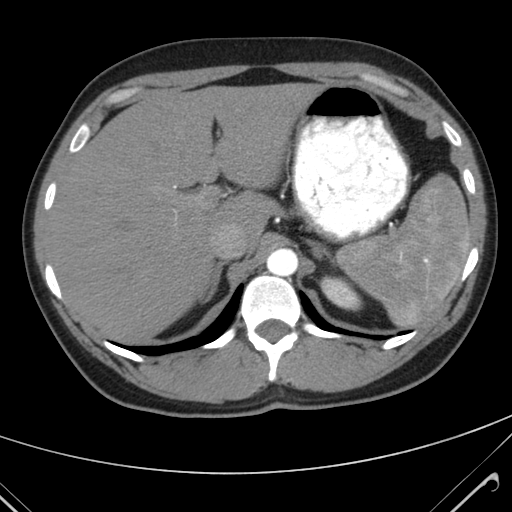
Picture 1: Arterial-phase CT, axial slice, soft-tissue window, mean of 3 thin slices.
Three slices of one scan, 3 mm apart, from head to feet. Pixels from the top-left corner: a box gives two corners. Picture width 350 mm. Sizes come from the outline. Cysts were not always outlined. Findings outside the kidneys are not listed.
- Left kidney: 3.2 × 1.8 cm; box x1=320 y1=276 x2=361 y2=309
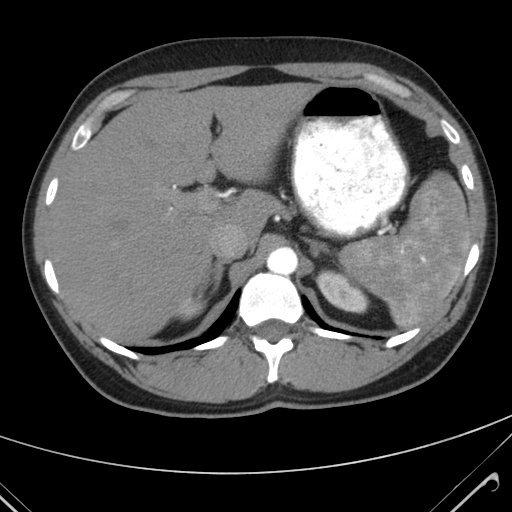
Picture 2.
- Right kidney: 2.0 cm in long axis; box x1=179 y1=297 x2=204 y2=318
- Left kidney: 4.1 cm in long axis; box x1=317 y1=271 x2=368 y2=312
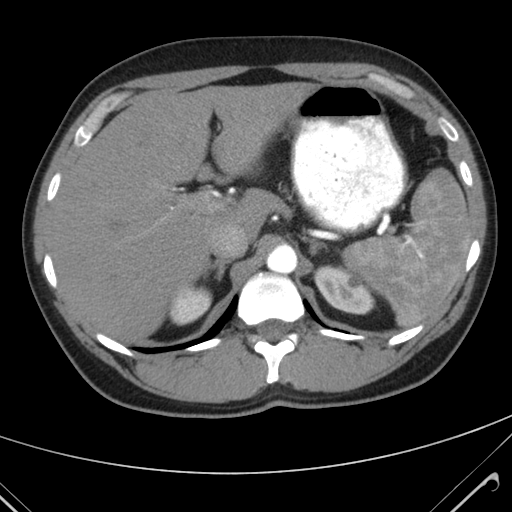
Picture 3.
- Right kidney: 3.3 cm in long axis; box x1=170 y1=287 x2=211 y2=325
- Left kidney: 4.6 × 2.6 cm; box x1=315 y1=265 x2=373 y2=314